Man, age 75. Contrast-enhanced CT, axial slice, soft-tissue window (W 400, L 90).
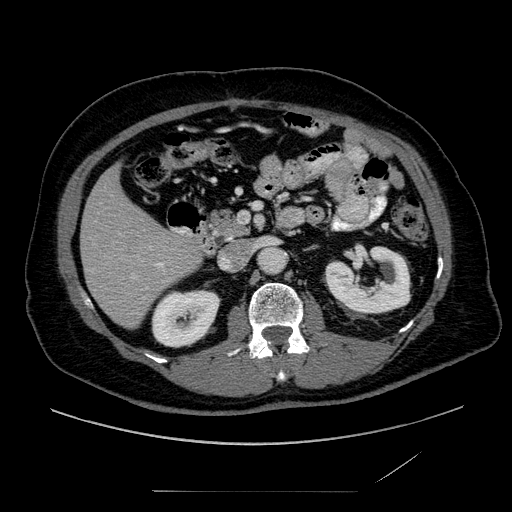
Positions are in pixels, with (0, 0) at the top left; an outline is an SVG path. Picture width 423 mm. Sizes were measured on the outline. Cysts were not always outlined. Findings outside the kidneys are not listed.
FINDINGS:
1. The right kidney is seen (64 × 47 mm); outline M197 290L216 293L220 300L215 318L201 339L190 345L171 347L155 339L152 329L153 311L166 294L171 291Z.
2. The left kidney is seen (75 × 58 mm, mean 175 HU); outline M375 246L385 247L402 256L408 269L410 297L408 304L399 308L378 313L351 310L333 297L326 283L325 269L332 261H342L352 267L356 257L365 256Z.
3. A left renal cyst is seen (20 mm in long axis, averaging 25 HU); outline M383 261H390L393 265L395 279L393 283L390 284L385 283L383 280V274L380 270V263Z.